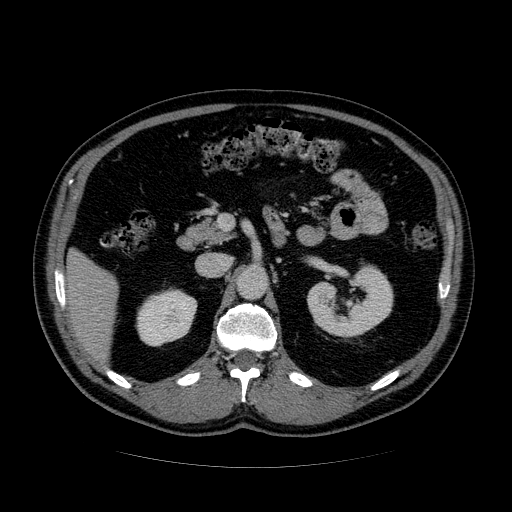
Picture 1: Venous-phase CT, axial slice, soft-tissue window.
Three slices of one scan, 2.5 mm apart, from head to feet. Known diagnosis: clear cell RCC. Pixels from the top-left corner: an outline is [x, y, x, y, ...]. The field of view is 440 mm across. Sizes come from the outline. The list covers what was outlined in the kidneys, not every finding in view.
The right kidney is seen (59 × 47 mm); outline [173, 287, 194, 297, 197, 304, 195, 314, 185, 335, 160, 346, 148, 346, 140, 340, 135, 326, 136, 313, 148, 295]. The picture shows the left kidney, 76 mm in long axis; outline [360, 262, 376, 265, 387, 276, 394, 293, 392, 310, 387, 318, 374, 328, 352, 337, 333, 335, 314, 324, 306, 300, 312, 285, 325, 280, 325, 275, 344, 269, 353, 274, 359, 269].
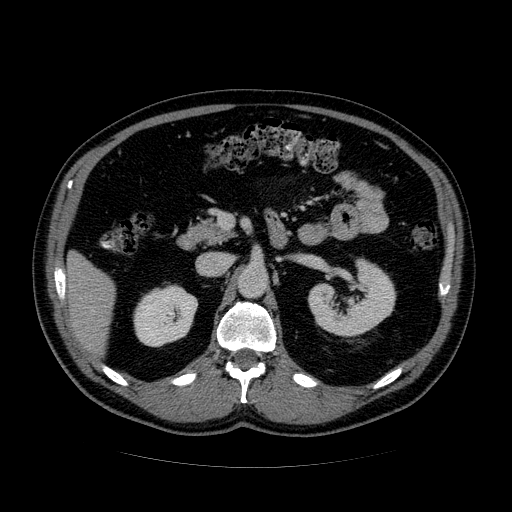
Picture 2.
The right kidney is seen (62 × 50 mm); outline [177, 285, 195, 296, 197, 307, 186, 336, 160, 346, 147, 346, 137, 338, 133, 314, 142, 295, 155, 287]. The left kidney is seen (77 × 65 mm); outline [356, 258, 363, 258, 386, 272, 393, 281, 396, 293, 394, 309, 374, 328, 359, 335, 346, 337, 328, 332, 315, 323, 307, 301, 308, 294, 313, 285, 319, 283, 332, 285, 337, 295, 335, 301, 339, 302, 341, 309, 347, 305, 341, 297, 357, 295, 362, 297, 363, 293, 358, 289, 349, 291, 346, 281, 334, 276, 328, 280, 325, 277, 326, 274, 342, 269, 350, 271, 355, 277, 357, 270, 354, 261].
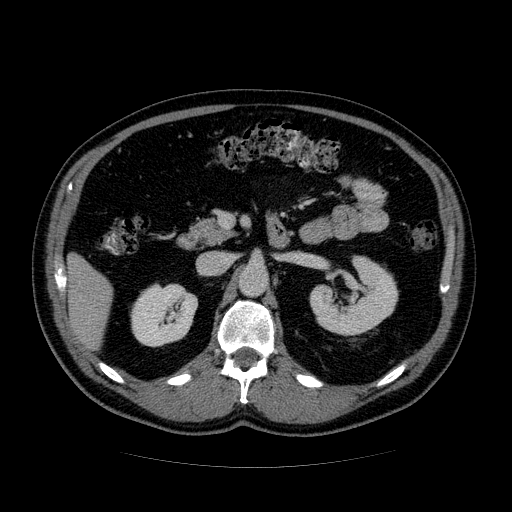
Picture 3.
The picture shows the right kidney, 64 × 54 mm; outline [155, 284, 162, 287, 170, 284, 181, 285, 186, 291, 195, 295, 197, 300, 193, 321, 188, 332, 181, 339, 161, 346, 141, 344, 132, 332, 130, 316, 132, 306, 140, 292]. The left kidney is seen (78 × 67 mm); outline [354, 255, 364, 256, 380, 264, 392, 274, 398, 291, 394, 311, 366, 332, 346, 336, 330, 332, 318, 325, 309, 302, 310, 292, 315, 285, 330, 285, 337, 293, 335, 302, 340, 299, 346, 305, 346, 300, 341, 295, 348, 295, 351, 291, 343, 278, 336, 276, 332, 284, 325, 277, 333, 271, 342, 269, 358, 280, 351, 260].